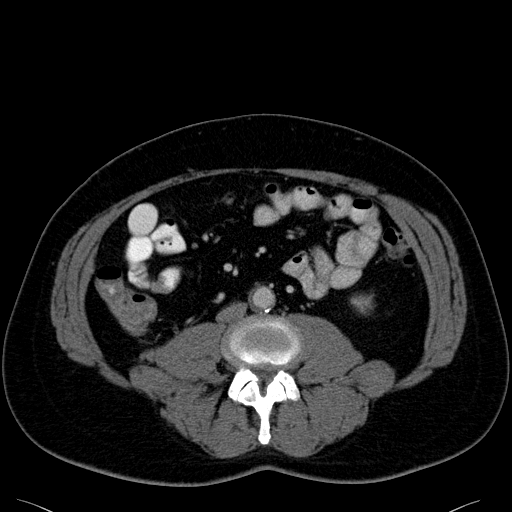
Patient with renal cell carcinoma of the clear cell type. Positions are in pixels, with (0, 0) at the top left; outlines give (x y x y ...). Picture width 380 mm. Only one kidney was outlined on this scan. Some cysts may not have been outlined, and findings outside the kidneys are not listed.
The left kidney is seen (19 × 16 mm, mean 55 HU); outline (355 294 372 294 374 305 369 314 363 314 356 311 350 303 350 298).
Axial slice of a venous-phase CT, soft-tissue window (W 450, L 110).